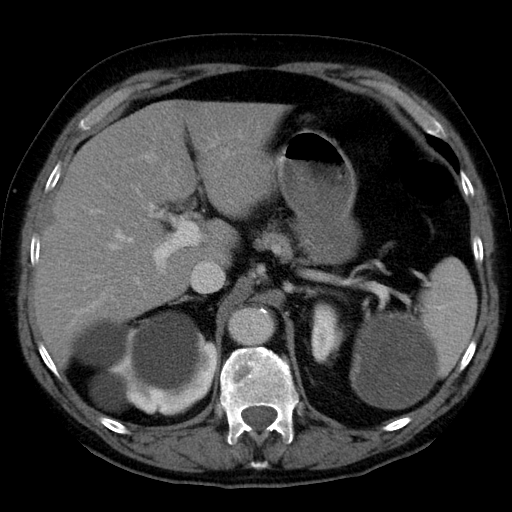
Contrast-enhanced CT (venous phase), axial slice, soft-tissue window (W 450, L 110).
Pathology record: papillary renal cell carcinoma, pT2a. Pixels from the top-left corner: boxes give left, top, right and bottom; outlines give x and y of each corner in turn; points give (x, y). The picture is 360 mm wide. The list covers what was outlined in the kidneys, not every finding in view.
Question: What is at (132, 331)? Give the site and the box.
Answer: Right kidney (part 1 of 2); <box>130 327 134 337</box>.
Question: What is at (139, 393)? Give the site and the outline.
Answer: Right kidney (part 2 of 2); <outline>199 333 213 342 217 352 217 366 207 393 188 410 177 414 150 414 129 403 128 376 112 369 121 361 129 349 135 378 147 386 177 390 190 383 198 369</outline>.
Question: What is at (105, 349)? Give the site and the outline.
Answer: Cyst in the right kidney, 91 × 63 mm; <outline>163 312 176 312 192 321 198 332 199 356 197 369 190 383 176 389 164 389 143 383 133 373 129 349 121 361 111 368 127 376 129 383 128 402 123 409 117 411 106 410 97 406 90 394 90 385 99 368 82 362 72 353 72 340 84 326 107 319 131 327 130 337 134 327</outline>.
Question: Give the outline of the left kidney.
Answer: <outline>320 302 329 303 336 309 345 334 336 355 325 363 316 362 310 346 312 312</outline>, 44 × 25 mm.
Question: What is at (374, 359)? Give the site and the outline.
Answer: Tumor in the left kidney, 71 × 63 mm; <outline>376 311 409 312 420 323 435 352 437 380 426 396 400 409 386 409 366 402 357 396 351 385 350 371 357 331 365 316</outline>.